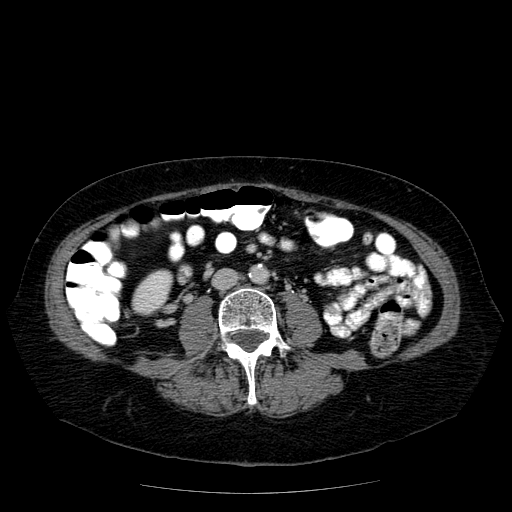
TECHNIQUE: Axial slice of a delayed-phase CT, soft-tissue window (W 400, L 90).
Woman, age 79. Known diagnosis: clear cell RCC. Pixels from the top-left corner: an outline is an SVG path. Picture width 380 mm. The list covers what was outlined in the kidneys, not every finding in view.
FINDINGS: The right kidney is seen (4.1 × 2.4 cm); outline M161 269L169 270L172 274L173 280L166 302L156 311L148 315L133 312L131 301L137 284L153 271Z.